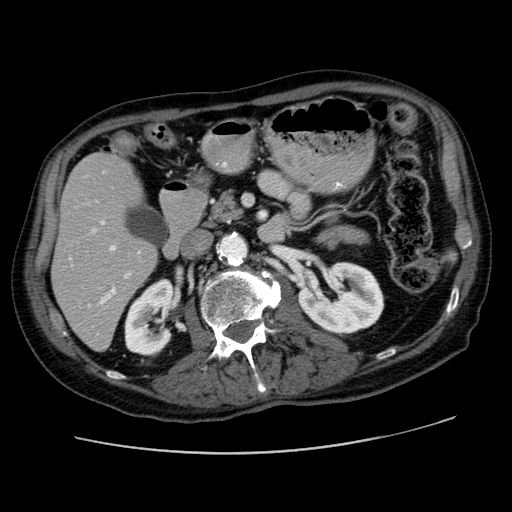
Picture 1: Axial slice of a contrast-enhanced CT, soft-tissue window (W 450, L 110).
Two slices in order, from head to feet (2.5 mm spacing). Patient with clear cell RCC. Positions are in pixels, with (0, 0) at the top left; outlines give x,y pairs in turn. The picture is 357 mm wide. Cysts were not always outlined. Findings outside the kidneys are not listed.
Right kidney: 5.7 × 3.5 cm; outline (163,279,168,280,172,285,173,321,169,319,166,323,170,328,170,340,153,355,129,351,125,344,124,326,131,303,147,286). The picture shows the left kidney, 6.0 × 5.0 cm; outline (338,262,354,263,369,270,377,281,383,297,383,308,378,319,371,325,351,332,334,332,318,325,305,313,299,302,300,290,305,287,313,288,316,293,330,300,336,298,336,291,327,283,324,275).
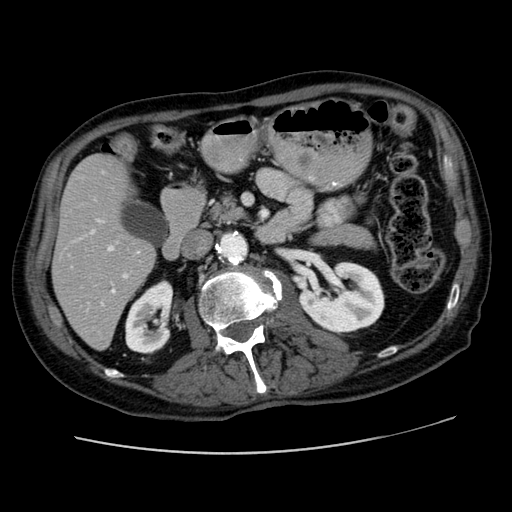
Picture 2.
The right kidney is seen (5.5 cm in long axis); outline (161,281,168,282,172,288,169,339,152,353,130,350,125,340,125,323,132,303,149,287). The left kidney is seen (5.9 × 5.0 cm, about 230 HU); outline (352,262,369,269,377,277,383,295,383,309,378,319,368,326,350,331,333,331,314,322,303,309,300,295,303,290,309,289,326,297,337,296,338,290,328,283,327,276,338,263).